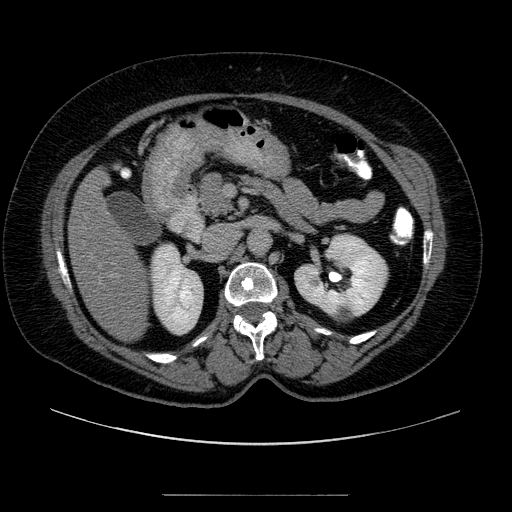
Picture 1: Delayed-phase CT, axial slice, soft-tissue window.
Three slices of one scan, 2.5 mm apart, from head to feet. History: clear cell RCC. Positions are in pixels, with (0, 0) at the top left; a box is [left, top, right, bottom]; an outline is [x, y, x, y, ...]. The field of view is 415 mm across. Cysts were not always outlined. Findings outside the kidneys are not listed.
FINDINGS:
1. The right kidney is seen (77 mm in long axis); outline [163, 242, 172, 242, 177, 246, 187, 267, 200, 276, 204, 288, 202, 308, 194, 328, 180, 335, 172, 334, 162, 326, 155, 315, 152, 303, 150, 259, 155, 246].
2. The edge of the cyst in the middle part of the left kidney is seen (7 × 5 mm); box [310, 279, 317, 285].
3. Left kidney: 78 mm in long axis; outline [348, 233, 361, 238, 385, 259, 389, 269, 389, 277, 377, 302, 361, 315, 354, 316, 351, 308, 345, 304, 338, 305, 333, 315, 327, 314, 305, 301, 294, 282, 295, 269, 313, 262, 314, 256, 323, 253, 336, 234].
4. Edge of the left renal cyst: 18 × 14 mm; outline [339, 305, 349, 306, 353, 314, 353, 319, 347, 322, 338, 322, 332, 316, 335, 314].
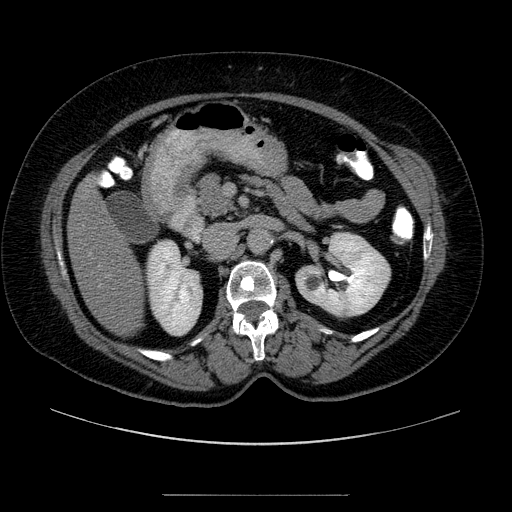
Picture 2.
FINDINGS:
1. The right kidney is seen (80 × 46 mm); outline [165, 239, 176, 242, 180, 254, 188, 259, 188, 267, 199, 272, 203, 289, 201, 311, 196, 322, 188, 333, 179, 336, 170, 335, 161, 328, 152, 313, 148, 299, 145, 274, 147, 254, 155, 242].
2. The picture shows a cyst in the middle part of the left kidney, 14 × 13 mm; outline [310, 275, 315, 275, 321, 280, 315, 290, 309, 290, 305, 285, 305, 280].
3. Left kidney: 79 mm in long axis; outline [345, 231, 359, 235, 385, 257, 390, 266, 390, 280, 377, 303, 360, 315, 332, 315, 305, 300, 295, 283, 297, 270, 314, 263, 316, 254, 327, 250, 329, 238, 335, 232].
4. Outer part of the left renal cyst: 8 mm in long axis; box [338, 316, 347, 319].
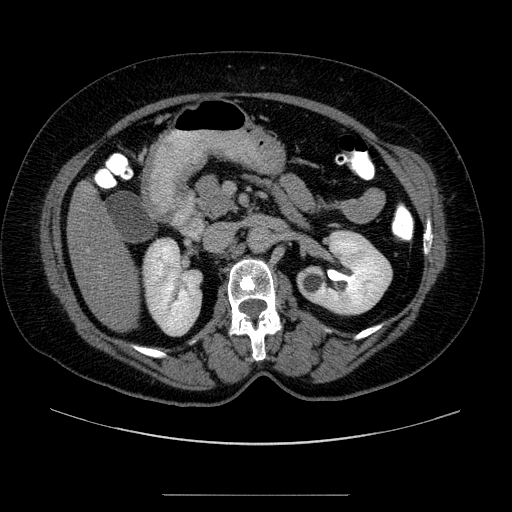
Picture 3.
FINDINGS:
1. The picture shows the right kidney, 82 × 50 mm; outline [163, 237, 177, 242, 180, 253, 189, 257, 190, 267, 201, 270, 203, 276, 199, 314, 191, 328, 180, 336, 166, 334, 155, 324, 144, 297, 143, 255, 151, 242].
2. The picture shows a cyst in the middle part of the left kidney, 17 × 16 mm; outline [311, 273, 315, 273, 320, 275, 322, 280, 321, 286, 319, 289, 314, 292, 305, 291, 303, 285, 303, 279, 306, 274].
3. The left kidney is seen (79 mm in long axis); outline [334, 230, 351, 230, 362, 234, 390, 263, 392, 276, 389, 287, 377, 303, 359, 314, 342, 315, 307, 299, 297, 284, 298, 273, 306, 267, 340, 268, 316, 257, 321, 248, 327, 248, 324, 242].